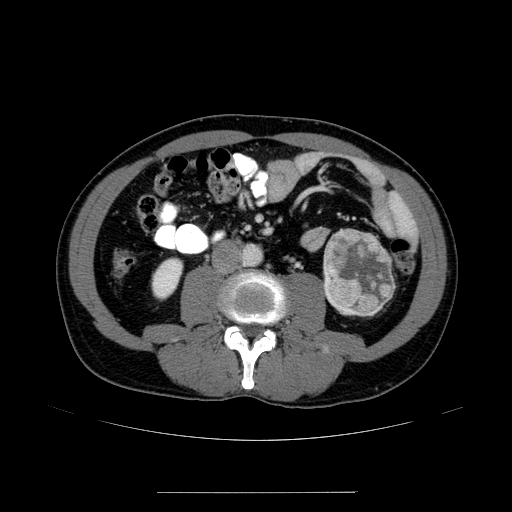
Picture 1: Contrast-enhanced CT, axial slice, soft-tissue window.
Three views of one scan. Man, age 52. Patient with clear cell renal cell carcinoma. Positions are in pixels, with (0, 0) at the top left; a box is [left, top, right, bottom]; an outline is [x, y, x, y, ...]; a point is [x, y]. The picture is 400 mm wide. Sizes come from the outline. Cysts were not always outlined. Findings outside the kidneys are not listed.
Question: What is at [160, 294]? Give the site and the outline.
Answer: Right kidney, 37 × 22 mm; outline [169, 257, 177, 257, 182, 261, 183, 265, 177, 287, 174, 293, 166, 299, 161, 300, 156, 299, 153, 296, 151, 289, 152, 275, 157, 265, 162, 260].
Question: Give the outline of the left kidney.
Answer: Outline [326, 297, 340, 312, 354, 315, 346, 315, 340, 313, 331, 305].
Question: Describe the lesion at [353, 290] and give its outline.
Answer: Mass in the left kidney, 74 × 57 mm; outline [340, 228, 354, 228, 372, 233, 392, 258, 396, 284, 393, 297, 372, 316, 343, 313, 325, 294, 325, 245, 331, 234].
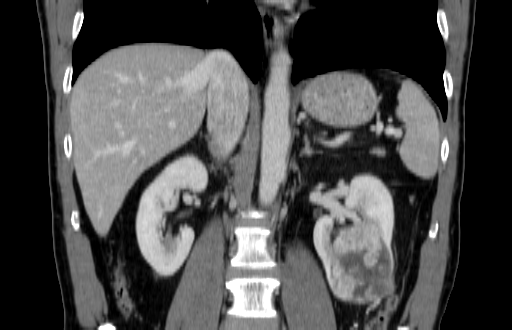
Picture 2: Contrast-enhanced CT, coronal reformat, soft-tissue window (W 400, L 90).
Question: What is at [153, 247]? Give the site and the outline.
Answer: Right kidney (part 1 of 2); outline [192, 154, 204, 164, 207, 174, 205, 188, 198, 194, 189, 192, 180, 199, 175, 210, 167, 214, 166, 221, 171, 225, 174, 234, 177, 233, 179, 225, 188, 225, 194, 231, 194, 239, 180, 269, 164, 278, 154, 271, 140, 252, 135, 236, 135, 216, 140, 195, 163, 167, 177, 157].
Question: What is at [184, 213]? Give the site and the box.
Answer: Right kidney (part 2 of 2), 8 × 5 mm; box [177, 211, 186, 217].
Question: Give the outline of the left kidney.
Answer: Outline [360, 173, 370, 173, 378, 177, 388, 188, 394, 203, 394, 229, 390, 245, 384, 242, 381, 231, 374, 225, 347, 220, 347, 226, 342, 228, 323, 258, 320, 258, 313, 241, 313, 232, 318, 218, 336, 210, 343, 200, 338, 196, 353, 177].
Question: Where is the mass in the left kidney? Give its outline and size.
Answer: Outline [351, 224, 371, 224, 379, 228, 384, 242, 391, 247, 395, 260, 394, 293, 368, 303, 349, 303, 335, 297, 325, 278, 322, 261, 342, 228], 66 mm in long axis.
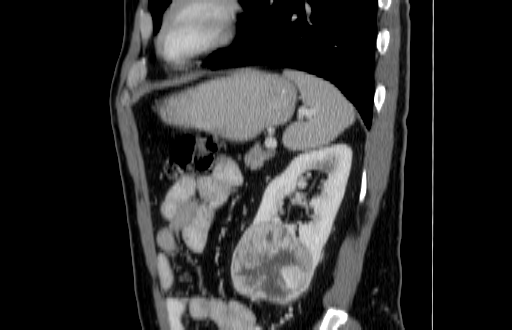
Picture 3: Contrast-enhanced CT, sagittal reformat, soft-tissue window.
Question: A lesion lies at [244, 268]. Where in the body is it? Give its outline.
Answer: Mass in the left kidney, 69 × 66 mm; outline [261, 221, 280, 224, 312, 254, 316, 267, 310, 284, 291, 303, 253, 300, 238, 293, 233, 287, 230, 274, 231, 256, 242, 234, 250, 225].
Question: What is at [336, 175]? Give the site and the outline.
Answer: Left kidney; outline [330, 144, 346, 144, 352, 152, 347, 184, 324, 244, 322, 258, 317, 264, 310, 250, 282, 225, 269, 220, 256, 223, 252, 221, 266, 185, 294, 157, 303, 151, 315, 151].
Whole mass in the left kidney: 74 × 57 mm across and 65 mm from top to bottom; volume about 130 mL.